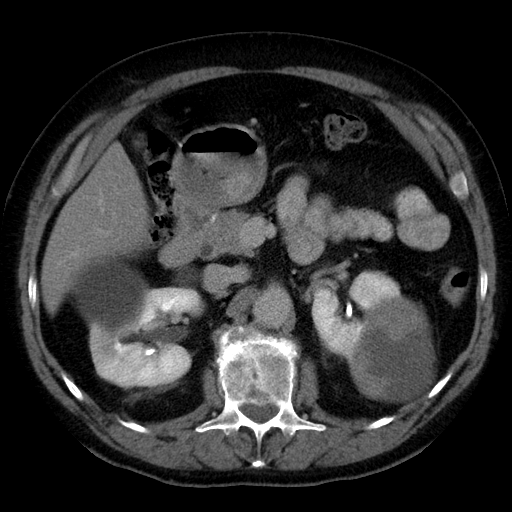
Picture 1: Delayed-phase CT, axial slice, soft-tissue window (W 450, L 110).
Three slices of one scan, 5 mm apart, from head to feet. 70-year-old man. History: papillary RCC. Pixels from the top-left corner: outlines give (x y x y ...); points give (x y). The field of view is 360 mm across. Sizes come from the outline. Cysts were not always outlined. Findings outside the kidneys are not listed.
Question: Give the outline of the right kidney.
Answer: Outline (177 286 195 289 201 295 205 304 203 313 191 319 189 332 178 342 192 355 190 368 181 378 166 384 125 388 99 377 88 344 88 325 97 325 103 331 113 333 138 321 149 288), 9.2 cm in long axis.
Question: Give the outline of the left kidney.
Answer: Outline (365 270 381 271 395 279 401 294 383 296 366 308 347 362 322 345 311 317 312 294 322 278 348 273 350 281).
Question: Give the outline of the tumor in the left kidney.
Answer: Outline (402 295 420 304 431 327 435 377 426 394 407 402 388 402 365 397 360 393 353 381 348 364 348 357 366 309 383 296), 7.7 × 6.3 cm, about 50 HU.
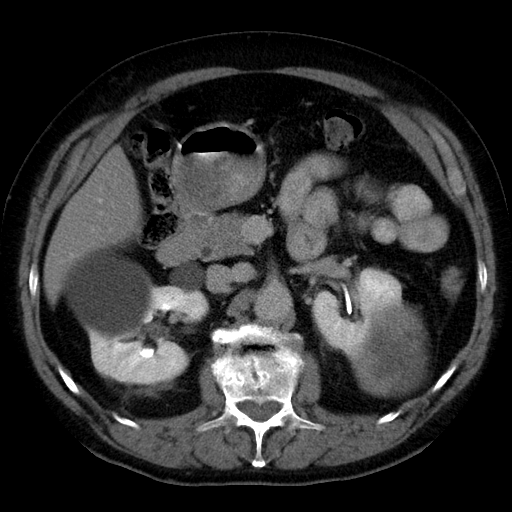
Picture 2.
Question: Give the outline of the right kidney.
Answer: Outline (170 284 187 294 198 290 203 291 208 301 209 310 207 316 195 325 194 332 178 332 183 324 180 321 171 328 172 334 178 339 180 346 189 357 186 369 176 378 152 384 126 384 103 377 95 370 85 330 92 330 110 338 137 329 151 307 151 289 154 285).
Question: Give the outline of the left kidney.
Answer: Outline (367 267 386 270 399 280 403 301 387 302 371 311 362 336 349 357 327 346 311 313 312 302 320 289 338 294 324 283 325 280 347 271 354 274).
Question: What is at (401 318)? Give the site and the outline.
Answer: Tumor in the left kidney, 7.0 × 5.6 cm, averaging 55 HU; outline (403 302 416 309 427 333 426 379 407 394 374 396 359 388 350 355 363 336 371 311 387 303).
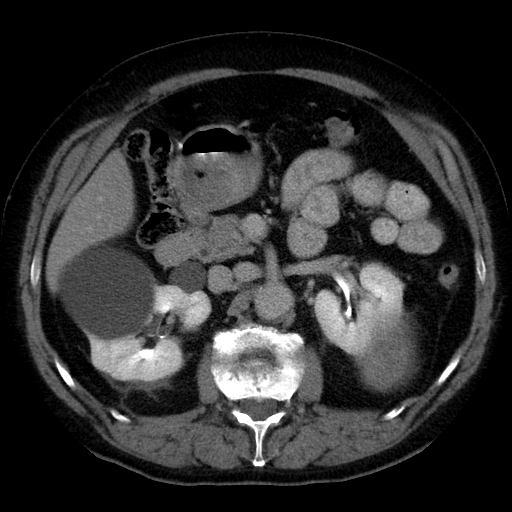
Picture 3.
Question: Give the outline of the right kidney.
Answer: Outline (157 283 170 283 188 295 200 290 207 293 211 305 210 314 197 331 180 333 178 331 178 323 173 325 171 334 180 336 182 339 181 347 185 362 172 377 148 382 119 381 99 371 92 364 90 342 84 332 101 340 111 340 142 330 154 310).
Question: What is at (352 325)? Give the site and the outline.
Answer: Left kidney; outline (376 261 394 271 403 282 404 309 392 309 375 317 364 345 353 357 327 341 312 306 319 290 325 288 334 290 332 276 347 269 354 272 365 262).
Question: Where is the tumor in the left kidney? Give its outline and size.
Answer: Outline (392 310 409 312 416 326 418 368 407 384 383 393 372 390 360 381 354 356 365 345 375 317), 6.1 × 4.2 cm, about 60 HU.